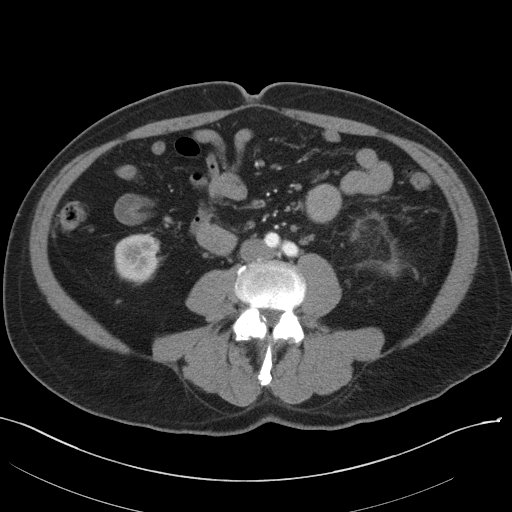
Picture 1: Contrast-enhanced CT, axial slice, soft-tissue window.
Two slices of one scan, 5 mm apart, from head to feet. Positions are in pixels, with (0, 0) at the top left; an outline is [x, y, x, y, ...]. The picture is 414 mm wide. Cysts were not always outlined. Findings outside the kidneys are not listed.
[{"finding": "right kidney", "details": "43 × 40 mm", "outline": "[136, 234, 148, 234, 159, 241, 159, 251, 156, 254, 159, 257, 158, 267, 150, 279, 138, 284, 123, 279, 116, 272, 114, 264, 114, 251, 116, 244, 124, 237]"}, {"finding": "edge of the mass in the left kidney (part 1 of 2)", "details": "19 × 9 mm", "outline": "[358, 220, 364, 220, 363, 223, 365, 226, 365, 228, 359, 230, 359, 237, 352, 239, 352, 233, 356, 222]"}, {"finding": "edge of the mass in the left kidney (part 2 of 2)", "details": "30 × 16 mm", "outline": "[394, 256, 398, 258, 402, 265, 400, 270, 398, 272, 397, 275, 392, 275, 386, 271, 382, 272, 380, 269, 374, 264, 368, 265, 365, 264, 371, 261, 387, 263]"}]
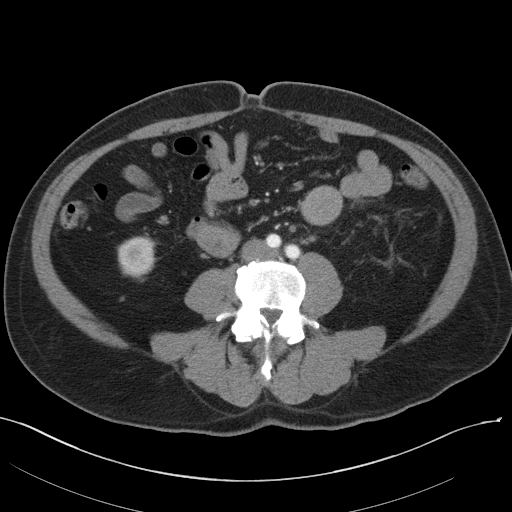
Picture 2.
[{"finding": "right kidney", "details": "37 mm in long axis", "outline": "[132, 237, 149, 237, 154, 243, 155, 260, 152, 268, 147, 274, 138, 278, 123, 275, 118, 261, 118, 247, 124, 240]"}]